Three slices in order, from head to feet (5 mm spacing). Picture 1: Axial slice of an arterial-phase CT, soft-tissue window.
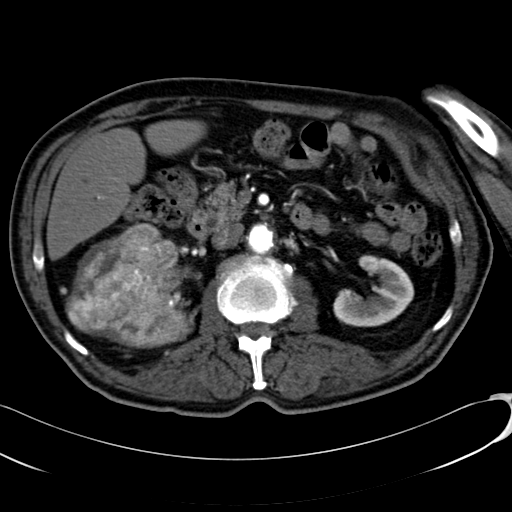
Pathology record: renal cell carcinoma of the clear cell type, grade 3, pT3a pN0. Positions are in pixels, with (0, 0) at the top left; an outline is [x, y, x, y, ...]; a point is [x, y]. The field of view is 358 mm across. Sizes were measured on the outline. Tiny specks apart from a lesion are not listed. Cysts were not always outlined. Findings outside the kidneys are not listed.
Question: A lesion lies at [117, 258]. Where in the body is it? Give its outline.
Answer: Mass in the right kidney, 9.2 × 8.4 cm; outline [133, 226, 172, 239, 178, 248, 178, 264, 185, 273, 179, 292, 182, 309, 192, 324, 186, 338, 151, 348, 135, 348, 76, 329, 66, 314, 65, 302, 73, 290, 78, 263, 91, 246].
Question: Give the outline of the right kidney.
Answer: Outline [139, 223, 148, 223, 157, 227, 161, 235, 155, 234, 151, 232, 143, 229, 142, 227, 134, 225, 131, 226].
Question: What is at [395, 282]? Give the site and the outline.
Answer: Left kidney, 5.9 × 5.0 cm; outline [363, 255, 386, 258, 407, 273, 413, 285, 414, 294, 407, 307, 395, 319, 380, 325, 356, 326, 343, 323, 332, 308, 342, 288, 351, 288, 365, 298, 372, 294, 372, 283, 378, 283, 378, 278, 370, 276, 359, 267, 359, 257].
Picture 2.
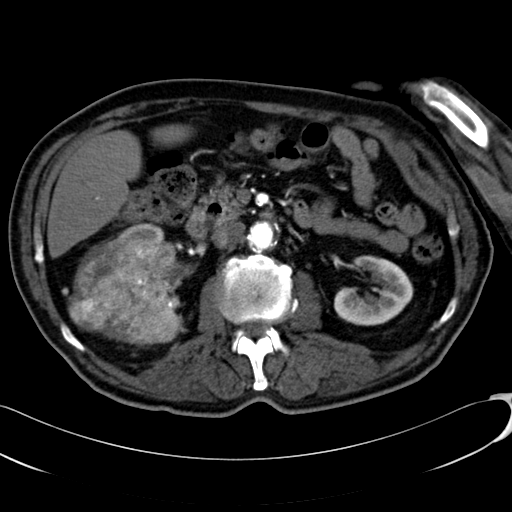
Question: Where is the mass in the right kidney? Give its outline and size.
Answer: Outline [120, 234, 173, 242, 176, 260, 183, 266, 183, 276, 174, 291, 179, 302, 175, 312, 181, 319, 181, 325, 173, 340, 137, 345, 108, 338, 100, 332, 86, 330, 74, 323, 68, 309, 69, 298, 74, 292, 75, 275, 81, 258, 90, 247], 8.9 × 8.6 cm.
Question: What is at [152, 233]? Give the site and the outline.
Answer: Right kidney, 3.1 × 1.0 cm; outline [149, 223, 161, 227, 164, 239, 159, 240, 136, 234, 125, 235, 121, 233, 125, 228, 132, 225].
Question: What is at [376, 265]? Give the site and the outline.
Answer: Left kidney, 5.7 × 5.0 cm; outline [360, 255, 376, 256, 394, 263, 407, 275, 413, 288, 411, 299, 393, 318, 380, 324, 359, 325, 347, 322, 340, 318, 334, 307, 336, 293, 342, 286, 357, 287, 357, 292, 361, 297, 367, 293, 376, 297, 378, 295, 371, 289, 373, 286, 380, 286, 371, 282, 369, 271, 361, 272, 350, 267, 355, 257].
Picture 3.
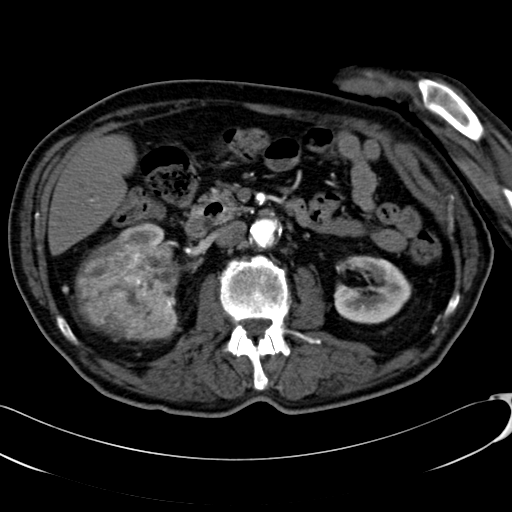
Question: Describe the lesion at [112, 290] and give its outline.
Answer: Mass in the right kidney, 8.2 cm in long axis; outline [118, 236, 137, 241, 164, 242, 172, 246, 173, 259, 181, 268, 174, 292, 176, 323, 171, 336, 146, 341, 115, 340, 83, 321, 77, 311, 75, 280, 80, 264, 91, 250].
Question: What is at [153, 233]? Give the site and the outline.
Answer: Right kidney, 3.5 cm in long axis; outline [148, 222, 161, 226, 164, 233, 164, 239, 168, 241, 154, 242, 149, 240, 123, 238, 119, 234, 125, 228].
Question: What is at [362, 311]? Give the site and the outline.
Answer: Left kidney, 5.5 × 5.0 cm; outline [366, 255, 383, 258, 393, 264, 411, 286, 409, 298, 396, 314, 378, 323, 361, 323, 344, 318, 335, 306, 334, 295, 337, 281, 364, 288, 374, 283, 354, 269, 346, 268, 343, 275, 339, 274, 337, 267, 345, 258].